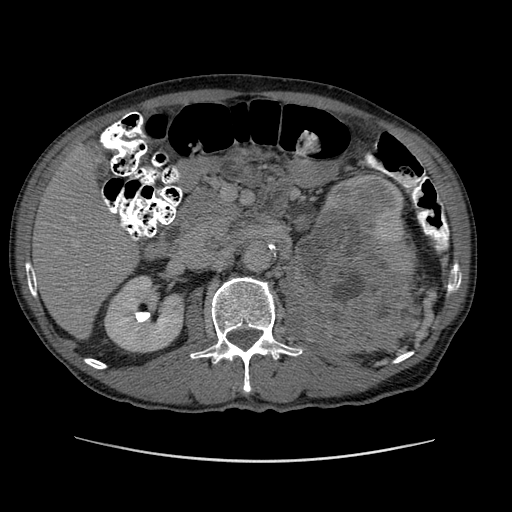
Picture 1: Delayed-phase CT, axial slice, soft-tissue window.
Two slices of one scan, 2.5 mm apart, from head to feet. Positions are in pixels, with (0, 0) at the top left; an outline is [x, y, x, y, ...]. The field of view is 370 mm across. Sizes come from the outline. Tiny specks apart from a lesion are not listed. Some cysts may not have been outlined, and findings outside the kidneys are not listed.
The picture shows the right kidney, 61 × 55 mm; outline [138, 276, 151, 278, 159, 287, 161, 299, 168, 293, 176, 293, 182, 296, 184, 303, 180, 333, 166, 347, 144, 353, 128, 351, 118, 346, 107, 334, 104, 323, 111, 298, 122, 285]. Mass in the left kidney: 130 × 95 mm; outline [357, 176, 361, 176, 361, 181, 373, 180, 384, 189, 391, 208, 387, 219, 389, 235, 398, 238, 404, 233, 414, 245, 419, 263, 412, 294, 419, 308, 419, 325, 412, 334, 401, 338, 398, 346, 391, 351, 338, 353, 308, 340, 303, 330, 303, 314, 298, 298, 285, 276, 285, 267, 294, 255, 297, 242, 310, 230, 296, 228, 297, 217, 304, 214, 312, 222, 331, 187]. The picture shows the left kidney, outline [360, 175, 379, 175, 400, 190, 403, 197, 401, 216, 404, 231, 401, 236, 392, 237, 389, 235, 388, 220, 392, 208, 384, 189, 373, 179, 361, 180].
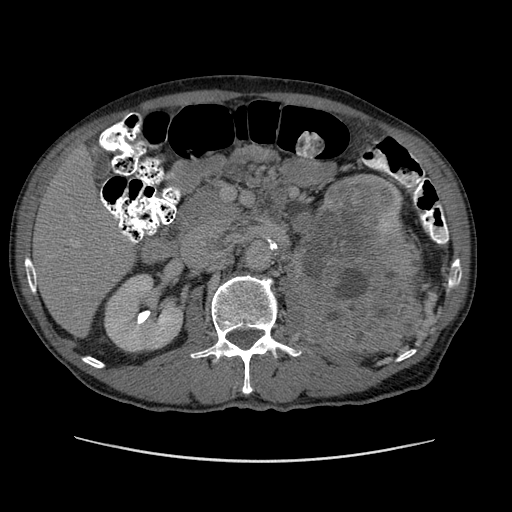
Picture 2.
The picture shows the right kidney, 58 × 56 mm; outline [137, 274, 147, 274, 162, 287, 161, 299, 168, 296, 175, 298, 182, 308, 183, 321, 179, 332, 163, 347, 130, 352, 116, 347, 108, 336, 104, 324, 105, 305, 126, 279]. A mass in the left kidney is seen (132 mm in long axis); outline [358, 174, 372, 177, 386, 189, 391, 203, 391, 219, 396, 225, 402, 224, 408, 236, 421, 252, 422, 282, 418, 297, 422, 321, 415, 336, 405, 340, 393, 352, 339, 352, 311, 343, 304, 331, 301, 294, 286, 275, 286, 265, 300, 238, 293, 229, 295, 217, 301, 211, 311, 213, 316, 209, 327, 187, 340, 178]. The left kidney is seen; outline [359, 174, 380, 176, 399, 189, 402, 198, 401, 224, 396, 224, 391, 218, 392, 204, 386, 188, 374, 178].
The mass in the left kidney proved to be renal cell carcinoma of the clear cell type.